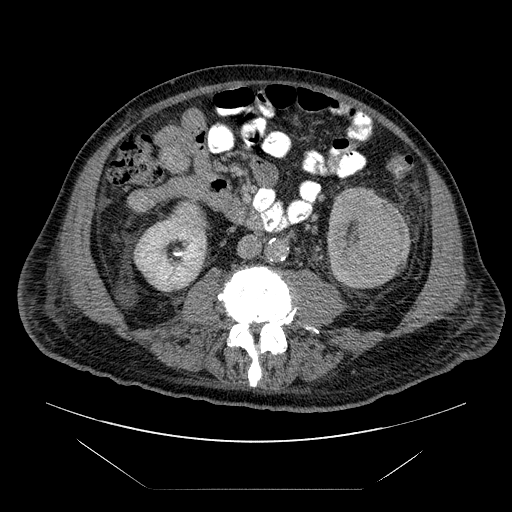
Picture 1: Axial slice of a contrast-enhanced CT, soft-tissue window (W 360, L 60).
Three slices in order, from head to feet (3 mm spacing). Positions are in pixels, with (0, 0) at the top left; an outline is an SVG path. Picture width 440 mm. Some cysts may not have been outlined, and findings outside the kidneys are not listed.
- Edge of the right renal cyst: 21 × 18 mm; outline M121 285L130 286L133 288L137 296L136 301L133 305L125 308L120 305L118 300L115 298V291L117 287Z
- Right kidney: 67 × 62 mm, averaging 120 HU; outline M169 216L187 231H205L207 250L202 269L191 284L177 291H161L148 284L135 266L134 248L144 230Z
- Edge of the mass in the right kidney: 36 × 26 mm; outline M187 200L195 202L201 206L209 227L203 231H199L197 229L194 232H190L175 222L170 215L175 204L179 201Z
- Left kidney: about 95 HU; outline M334 203L346 223L339 252V267L350 286L334 277L327 250L326 235Z
- Left renal cyst: 90 × 64 mm; outline M360 187L373 190L376 195L393 203L408 227L410 242L406 267L379 287H352L340 268V251L347 224L334 201L335 196L345 189Z
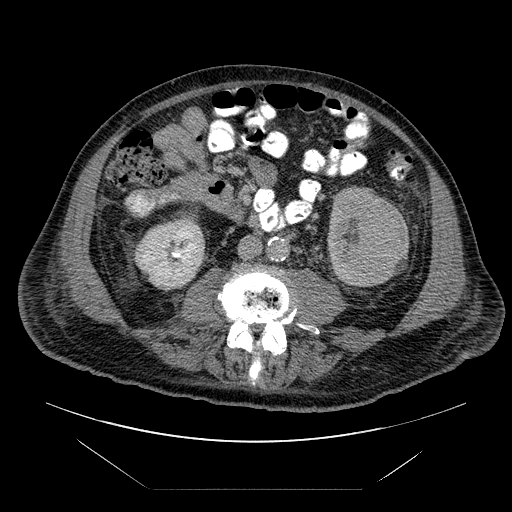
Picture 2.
- Right kidney: 66 mm in long axis, averaging 125 HU; outline M176 218L183 222L197 223L202 230L205 247L202 263L195 277L181 288L166 291L157 288L148 282L147 274L142 273L134 261L137 243L144 233L156 224Z
- Edge of the mass in the right kidney: 19 × 12 mm; outline M183 209H194L196 210L197 220L196 222L183 221L177 215V212Z
- Left kidney: averaging 100 HU; outline M332 210L343 226L339 262L346 283L336 276L327 247Z
- Left renal cyst: 90 mm in long axis; outline M355 186L372 189L399 210L408 229L407 270L376 285L347 284L340 262L344 226L333 209V198L342 189Z
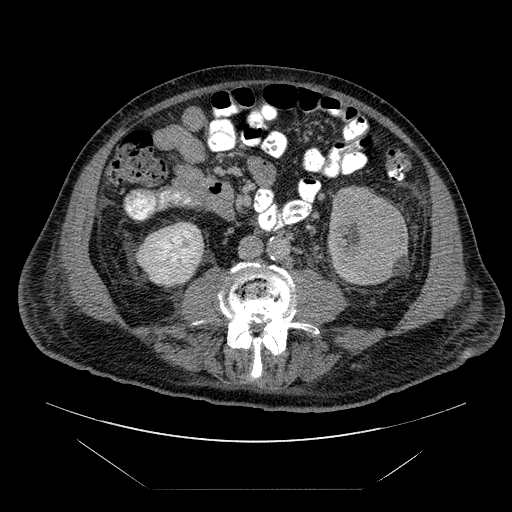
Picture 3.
- Right kidney: 63 mm in long axis, about 130 HU; outline M169 223H194L201 230L204 245L202 259L195 273L185 283L170 287L148 280L135 257L144 237L151 230Z
- Left kidney: about 105 HU; outline M332 214L339 235L338 256L343 278L335 270L328 249L327 237Z
- Left renal cyst: 94 mm in long axis; outline M353 185L366 187L375 194L385 197L400 211L408 234L410 267L407 274L389 277L377 284H354L344 279L339 256L337 220L332 212L333 196L340 188Z